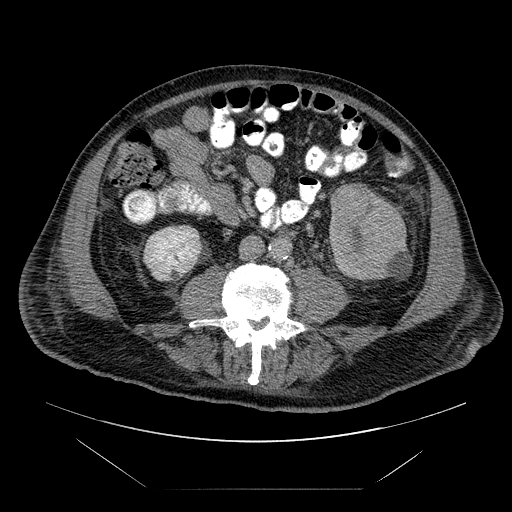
Contrast-enhanced CT, axial slice, soft-tissue window.
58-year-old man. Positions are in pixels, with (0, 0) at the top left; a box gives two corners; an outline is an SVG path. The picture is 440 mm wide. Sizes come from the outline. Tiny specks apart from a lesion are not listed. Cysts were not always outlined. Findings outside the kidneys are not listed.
[{"finding": "right kidney", "details": "56 mm in long axis", "outline": "M188 224L198 231L202 244L197 262L192 270L178 279L181 277L180 272L173 268L169 275L172 281L155 279L142 260L143 249L148 236L156 230L169 225Z"}, {"finding": "cyst in the lower pole of the right kidney", "details": "11 × 9 mm", "box": "x1=169 y1=269 x2=180 y2=280"}, {"finding": "left kidney", "outline": "M329 228V235L330 238V242L329 236Z"}, {"finding": "cyst in the left kidney", "details": "99 × 70 mm", "outline": "M348 183L366 184L400 213L406 229V245L412 257L411 272L406 279L397 280L389 276L365 281L348 277L339 269L330 235V201L335 189Z"}]